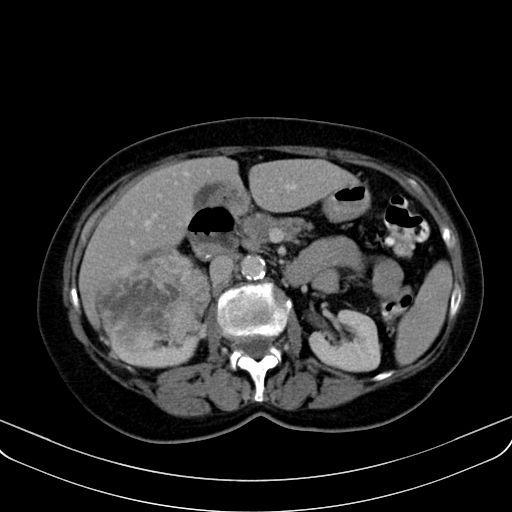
Axial slice of a venous-phase CT, soft-tissue window (W 400, L 90).
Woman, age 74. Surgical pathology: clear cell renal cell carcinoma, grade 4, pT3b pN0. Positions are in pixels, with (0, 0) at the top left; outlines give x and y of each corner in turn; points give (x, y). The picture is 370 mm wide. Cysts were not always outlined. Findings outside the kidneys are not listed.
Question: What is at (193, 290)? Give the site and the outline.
Answer: Right renal mass, 8.8 × 7.4 cm, mean 85 HU; <outline>170 250 176 250 192 258 195 266 206 274 210 285 210 299 200 320 200 330 189 334 179 343 159 340 144 350 116 354 111 347 101 315 92 301 95 290 114 271 133 260 146 259</outline>.
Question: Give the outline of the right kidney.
Answer: <outline>199 331 200 333 193 355 180 364 164 367 137 366 121 360 118 356 123 352 131 354 144 351 160 341 179 344 190 334</outline>, averaging 140 HU.
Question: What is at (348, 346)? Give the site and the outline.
Answer: Left kidney, 5.5 × 4.4 cm, mean 140 HU; <outline>342 309 360 312 372 319 376 326 380 348 379 363 368 371 355 372 327 364 312 351 309 336 322 329 330 341 343 337 349 338 351 335 348 332 334 325 333 321</outline>.